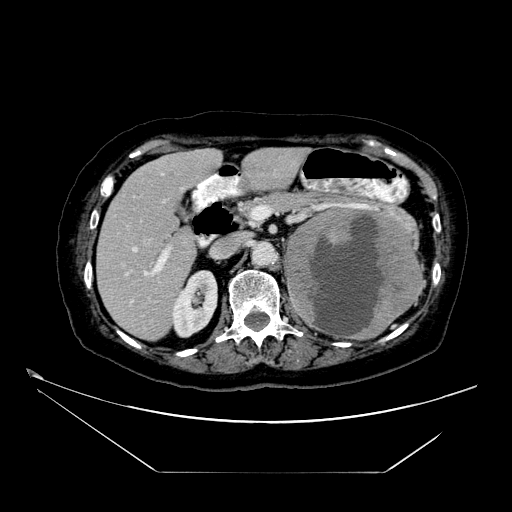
Picture 1: Contrast-enhanced CT, axial slice, soft-tissue window (W 300, L 70).
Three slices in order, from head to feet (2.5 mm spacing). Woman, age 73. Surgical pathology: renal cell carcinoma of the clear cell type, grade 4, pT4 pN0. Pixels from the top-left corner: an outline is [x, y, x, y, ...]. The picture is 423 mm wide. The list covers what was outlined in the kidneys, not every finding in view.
Right kidney: 6.0 cm in long axis; outline [197, 271, 210, 271, 217, 284, 216, 307, 204, 328, 188, 337, 181, 337, 173, 328, 173, 305, 192, 274]. The picture shows the region outlined for the mass in the left kidney, outline [335, 204, 367, 204, 374, 207, 379, 215, 383, 249, 394, 270, 408, 278, 419, 271, 421, 272, 421, 289, 417, 297, 386, 329, 371, 339, 336, 339, 312, 329, 301, 319, 291, 304, 283, 263, 288, 239, 298, 226, 315, 214, 328, 209].
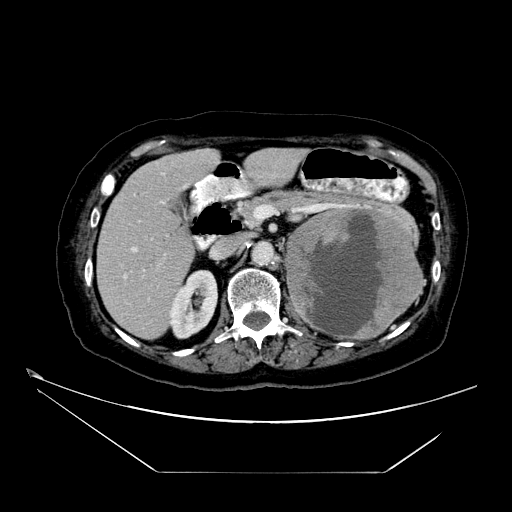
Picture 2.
The right kidney is seen (6.2 × 3.5 cm); outline [193, 271, 210, 271, 217, 286, 217, 302, 211, 319, 190, 336, 176, 337, 170, 321, 175, 295]. The region outlined for the mass in the left kidney is seen; outline [371, 202, 376, 204, 379, 212, 382, 245, 394, 270, 407, 276, 421, 272, 421, 288, 406, 310, 376, 337, 363, 340, 335, 339, 311, 328, 294, 310, 284, 264, 287, 242, 291, 232, 315, 215, 336, 205].
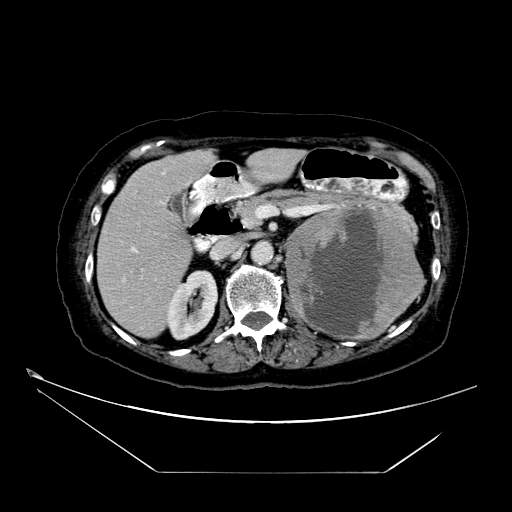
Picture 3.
The right kidney is seen (6.3 cm in long axis); outline [193, 271, 208, 271, 211, 273, 217, 289, 217, 299, 211, 319, 202, 329, 187, 338, 173, 338, 168, 327, 167, 312, 174, 291]. The region outlined for the mass in the left kidney is seen; outline [368, 200, 378, 204, 382, 248, 391, 265, 397, 271, 419, 272, 420, 286, 406, 310, 379, 336, 372, 339, 336, 339, 311, 328, 294, 309, 285, 265, 286, 243, 291, 232, 311, 217, 344, 204].